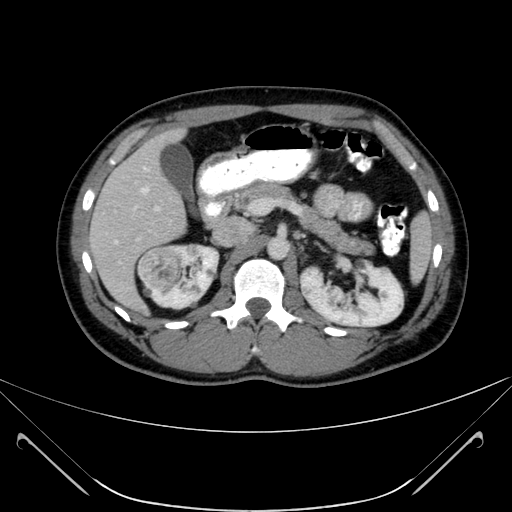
Picture 1: Axial slice of a venous-phase CT, soft-tissue window (W 360, L 60).
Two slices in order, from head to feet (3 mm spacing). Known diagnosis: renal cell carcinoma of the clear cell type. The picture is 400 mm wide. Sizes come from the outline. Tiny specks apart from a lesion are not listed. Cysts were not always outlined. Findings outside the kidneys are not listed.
FINDINGS:
1. The picture shows a right renal mass, 42 × 34 mm, mean 105 HU.
2. The right kidney is seen.
3. The left kidney (part 1 of 2) is seen (4 × 3 mm).
4. The picture shows the left kidney (part 2 of 2), 84 × 54 mm.
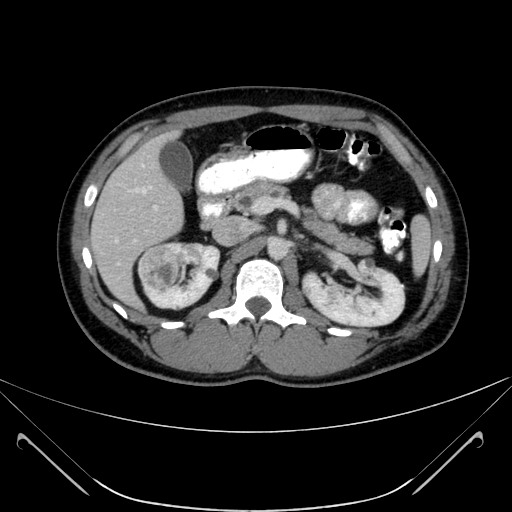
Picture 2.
FINDINGS:
1. Right renal mass: 36 mm in long axis, averaging 95 HU.
2. The right kidney is seen.
3. The left kidney is seen (83 × 53 mm).